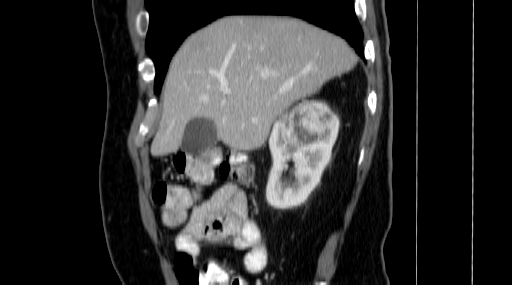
Sagittal reformat of a contrast-enhanced CT, soft-tissue window (W 400, L 90).
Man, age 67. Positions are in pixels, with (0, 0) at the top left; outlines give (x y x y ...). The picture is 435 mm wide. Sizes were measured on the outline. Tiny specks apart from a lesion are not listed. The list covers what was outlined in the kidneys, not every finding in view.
The picture shows the right kidney, outline (335 112 340 125 331 158 320 182 302 204 293 208 273 207 266 198 266 186 272 165 268 142 275 121 283 143 291 147 306 147 320 140 331 125). The picture shows a tumor in the right kidney, 5.1 cm in long axis, about 130 HU; outline (303 100 322 100 334 116 320 140 306 146 291 146 283 143 276 122 277 118 291 106).
Tissue diagnosis of the tumor in the right kidney: renal cell carcinoma of the clear cell type.